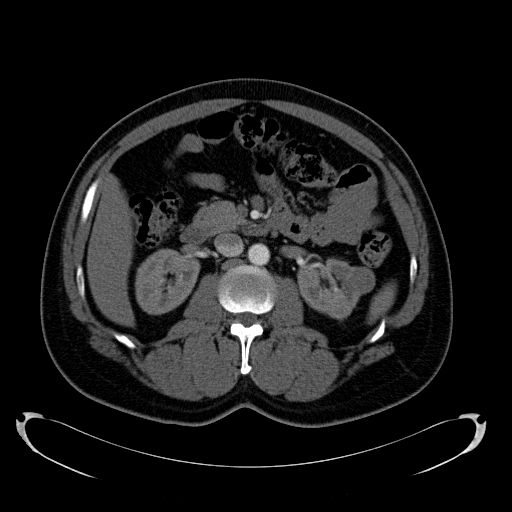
Picture 1: Axial slice of a contrast-enhanced CT (arterial phase), soft-tissue window (W 450, L 110).
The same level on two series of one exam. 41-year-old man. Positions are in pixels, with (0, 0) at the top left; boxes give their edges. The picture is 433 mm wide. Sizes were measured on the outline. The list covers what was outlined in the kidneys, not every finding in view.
FINDINGS:
1. Right kidney: 6.4 × 4.9 cm, about 70 HU; box (left=135, top=248, right=199, bottom=314).
2. Left kidney: 5.8 × 5.0 cm, mean 65 HU; box (left=297, top=258, right=361, bottom=319).
3. A mass in the middle part of the left kidney is seen (2.5 × 2.4 cm, mean 40 HU); box (left=347, top=267, right=374, bottom=293).
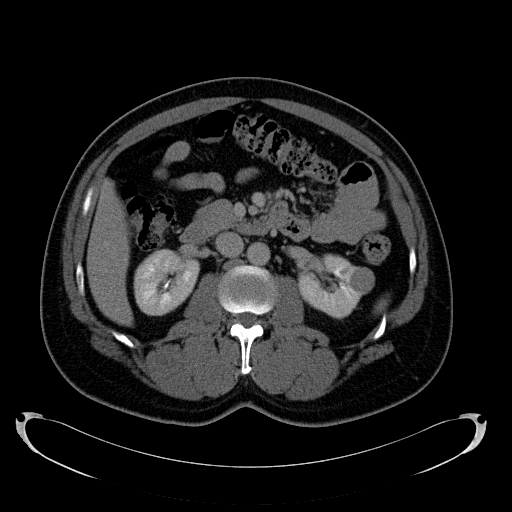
Picture 2: Axial slice of a contrast-enhanced CT, soft-tissue window (W 450, L 110).
FINDINGS:
1. The picture shows the right kidney, 6.5 × 5.0 cm, about 140 HU; box (left=133, top=248, right=199, bottom=316).
2. Left kidney: 5.8 cm in long axis; box (left=297, top=253, right=363, bottom=318).
3. A mass in the middle part of the left kidney is seen (2.4 cm in long axis, mean 70 HU); box (left=349, top=267, right=374, bottom=293).
Mean attenuation of the mass in the middle part of the left kidney: 40 HU on picture 1 (arterial phase) and 70 HU on picture 2.
IMPRESSION: Tissue diagnosis of the mass in the middle part of the left kidney: papillary renal cell carcinoma.